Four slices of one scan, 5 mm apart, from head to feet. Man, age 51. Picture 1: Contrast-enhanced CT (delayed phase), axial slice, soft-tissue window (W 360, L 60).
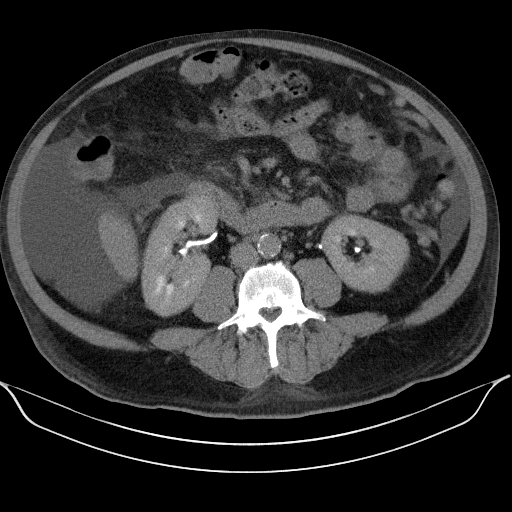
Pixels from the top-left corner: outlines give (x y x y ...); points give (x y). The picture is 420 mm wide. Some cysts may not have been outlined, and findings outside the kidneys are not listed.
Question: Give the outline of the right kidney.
Answer: Outline (188 196 208 197 217 205 218 221 205 251 210 262 206 280 194 302 183 311 169 316 156 314 144 306 141 288 142 259 148 235 156 219 170 203), 10.6 × 5.8 cm.
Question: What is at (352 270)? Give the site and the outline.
Answer: Left kidney, 7.5 × 6.1 cm; outline (345 214 361 215 399 231 407 239 409 259 387 290 376 293 355 290 337 276 322 250 322 234 331 219).
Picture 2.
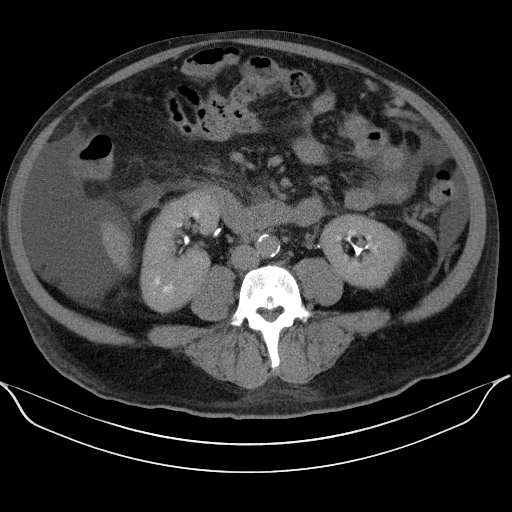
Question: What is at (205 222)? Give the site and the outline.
Answer: Right kidney, 10.7 cm in long axis; outline (195 190 215 196 219 206 218 227 212 237 204 239 207 244 205 250 209 255 210 265 198 292 190 302 174 312 161 314 144 303 139 284 147 232 152 220 167 201).
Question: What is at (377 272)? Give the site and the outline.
Answer: Left kidney, 7.3 × 5.8 cm; outline (347 213 360 214 375 219 399 233 404 240 406 253 383 287 372 290 359 288 346 282 334 271 319 242 322 230 331 219).
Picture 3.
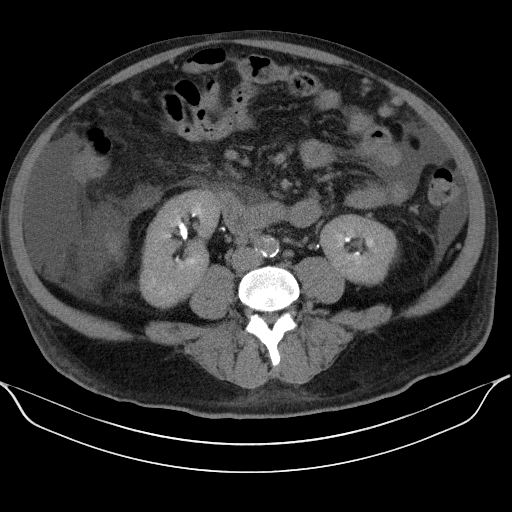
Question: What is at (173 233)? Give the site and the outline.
Answer: Right kidney, 10.6 × 5.9 cm; outline (190 189 208 190 218 199 219 216 217 227 207 240 207 269 184 301 166 309 157 308 145 302 138 283 146 229 166 199).
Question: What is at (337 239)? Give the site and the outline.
Answer: Left kidney, 6.8 × 5.5 cm; outline (343 214 356 214 374 219 394 231 399 243 399 254 382 282 372 285 347 280 336 271 319 243 320 231 327 221).
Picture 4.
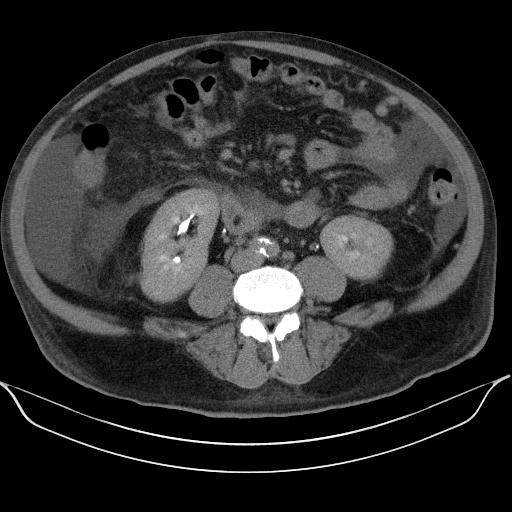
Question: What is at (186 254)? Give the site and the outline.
Answer: Right kidney, 10.3 cm in long axis; outline (193 187 210 190 218 199 219 212 208 245 207 264 186 293 170 303 156 303 143 294 139 283 140 249 144 230 157 208 166 198).
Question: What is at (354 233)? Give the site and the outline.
Answer: Left kidney, 6.2 × 5.2 cm; outline (352 214 375 221 389 229 393 239 393 249 389 261 377 279 370 281 353 279 326 258 319 236 327 222 339 216).